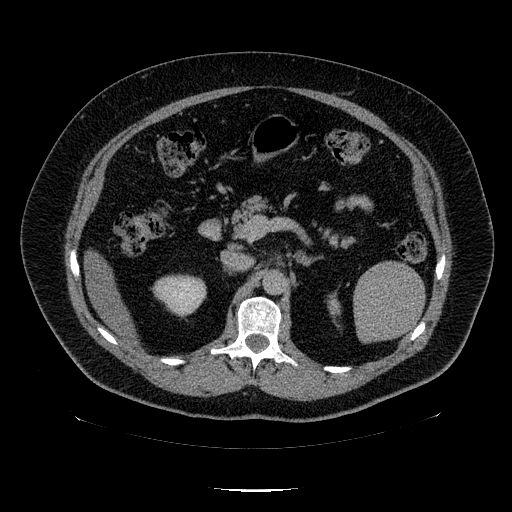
Contrast-enhanced CT, axial slice, soft-tissue window (W 360, L 60).
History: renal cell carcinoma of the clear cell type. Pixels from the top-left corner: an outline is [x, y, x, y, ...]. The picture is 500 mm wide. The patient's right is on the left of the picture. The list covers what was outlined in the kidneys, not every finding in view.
[{"finding": "right kidney", "details": "55 mm in long axis, averaging 110 HU", "outline": "[170, 274, 187, 274, 199, 277, 206, 286, 206, 296, 193, 312, 186, 316, 178, 316, 168, 311, 163, 303, 154, 297, 151, 288, 155, 280]"}, {"finding": "left kidney", "details": "27 × 14 mm, averaging 50 HU", "outline": "[333, 293, 336, 294, 336, 298, 340, 304, 341, 311, 339, 316, 336, 317, 335, 320, 330, 315, 327, 308, 326, 300, 328, 295]"}]